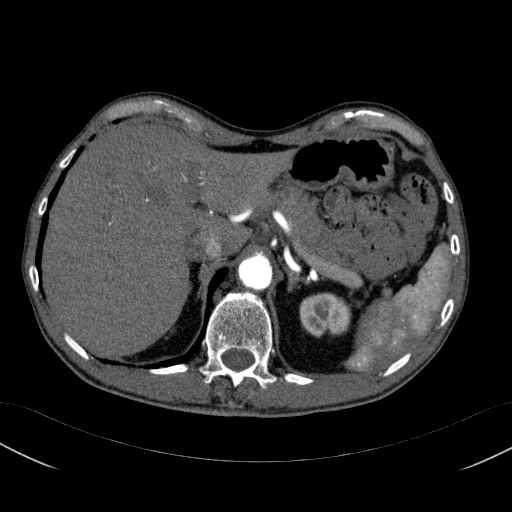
Picture 1: Axial slice of an arterial-phase CT, soft-tissue window, mean of 3 thin slices.
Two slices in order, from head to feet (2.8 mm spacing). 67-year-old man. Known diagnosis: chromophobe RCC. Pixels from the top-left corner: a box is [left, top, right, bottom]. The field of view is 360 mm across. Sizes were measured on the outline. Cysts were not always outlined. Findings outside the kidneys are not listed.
The picture shows the left kidney, 38 × 32 mm; box [300, 293, 350, 336].
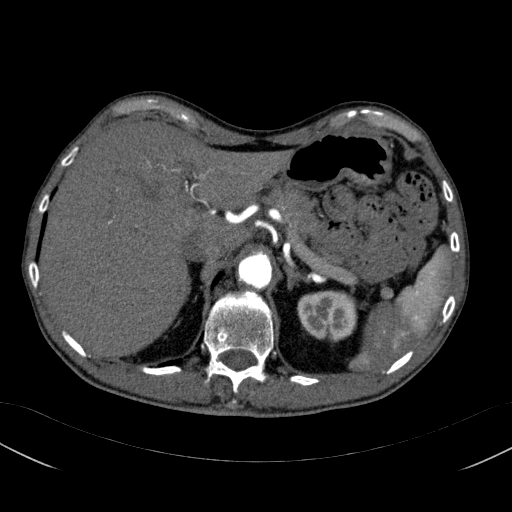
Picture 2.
The picture shows the left kidney, 44 × 38 mm; box [298, 290, 356, 341].